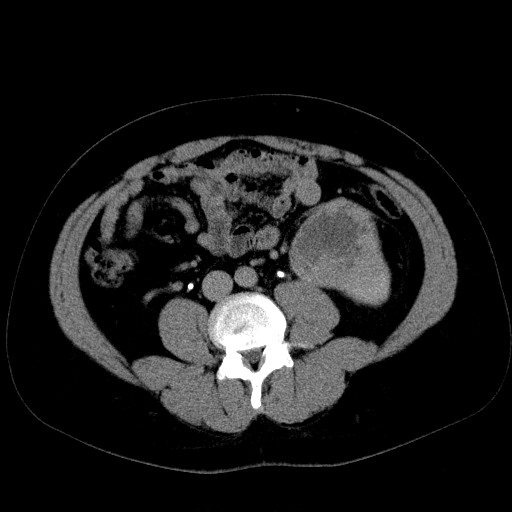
Delayed-phase CT, axial slice, soft-tissue window.
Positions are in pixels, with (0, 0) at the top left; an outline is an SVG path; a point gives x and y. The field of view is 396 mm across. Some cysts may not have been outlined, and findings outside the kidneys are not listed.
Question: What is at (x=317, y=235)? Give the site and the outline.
Answer: Mass in the left kidney, 7.6 × 7.3 cm; outline M336 198L351 201L372 214L386 265L371 282L346 292L321 287L299 278L292 271L289 257L291 243L311 210Z.
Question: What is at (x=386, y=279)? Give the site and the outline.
Answer: Left kidney; outline M387 266L390 272V291L384 303L377 305L357 303L343 293L372 282Z.
Tissue diagnosis of the mass in the left kidney: renal cell carcinoma of the clear cell type.